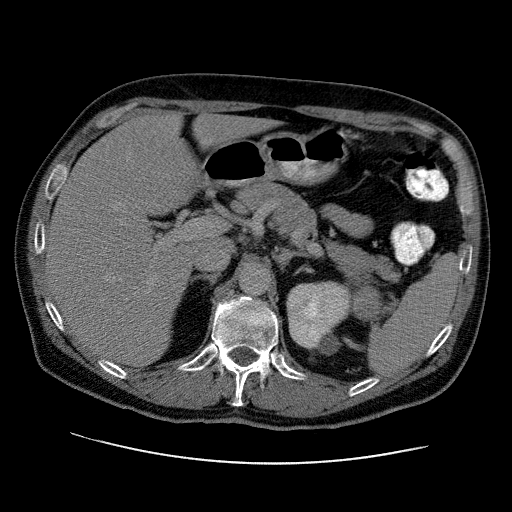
Picture 1: Contrast-enhanced CT (delayed phase), axial slice, soft-tissue window (W 450, L 110).
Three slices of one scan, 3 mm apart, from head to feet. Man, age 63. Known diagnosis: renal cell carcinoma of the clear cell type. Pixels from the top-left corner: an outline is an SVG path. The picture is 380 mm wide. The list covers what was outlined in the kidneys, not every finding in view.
- Left kidney: 58 × 44 mm, averaging 155 HU; outline M321 281L344 284L351 294L350 312L332 332L321 335L316 349H306L296 344L289 332L286 309L290 289L297 284Z
- Outer part of the tumor in the left kidney: 30 × 26 mm; outline M364 285H371L380 291L382 300L386 305V314L375 321H363L350 311L351 295L357 288Z
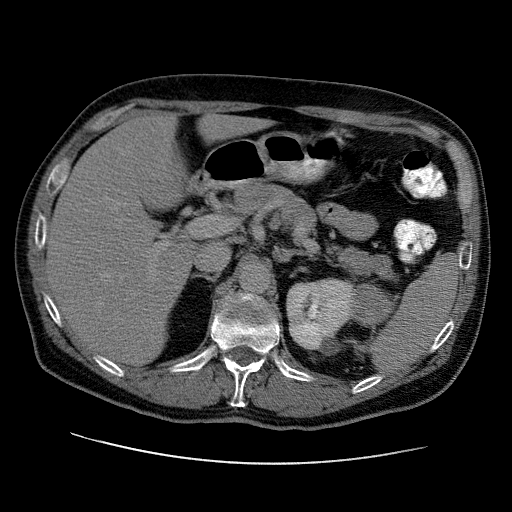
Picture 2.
- Left kidney: 61 mm in long axis, averaging 155 HU; outline M330 277L350 281L353 286L348 298L351 319L334 335L323 336L317 350H307L298 346L288 328L286 298L288 289L298 282Z
- Edge of the tumor in the left kidney: 35 mm in long axis; outline M366 282L379 285L389 293L395 303L394 309L388 318L379 324L370 326L358 323L351 317L349 310V297L354 286Z
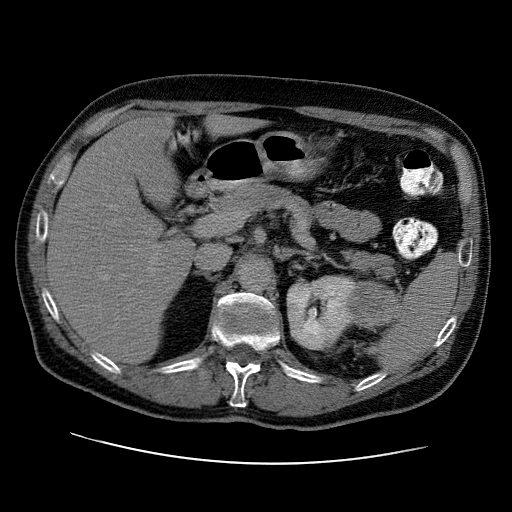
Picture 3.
- Left kidney: 64 mm in long axis, about 150 HU; outline M325 275L351 277L355 281L344 299V307L352 324L337 342L326 340L321 350H310L291 339L286 304L290 285L297 281L309 282Z
- Edge of the tumor in the left kidney: 42 × 37 mm; outline M371 279L385 283L400 295V309L396 318L387 325L368 329L352 324L345 308V300L356 281Z